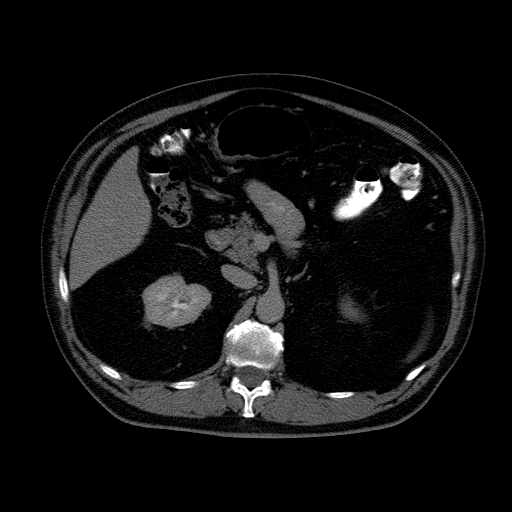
TECHNIQUE: Contrast-enhanced CT (delayed phase), axial slice, soft-tissue window (W 450, L 110).
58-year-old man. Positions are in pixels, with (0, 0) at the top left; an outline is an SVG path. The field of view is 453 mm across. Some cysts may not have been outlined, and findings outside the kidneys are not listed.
FINDINGS:
1. Right kidney: 64 × 47 mm, averaging 100 HU; outline M176 273L186 283L199 284L211 294L208 306L192 322L170 328L148 323L144 319L142 292L164 275Z.
2. The left kidney is seen (mean 10 HU); outline M347 297L351 298L354 303V307L358 308L361 313L364 315L363 319L359 321L353 320L343 316L340 307L342 298Z.